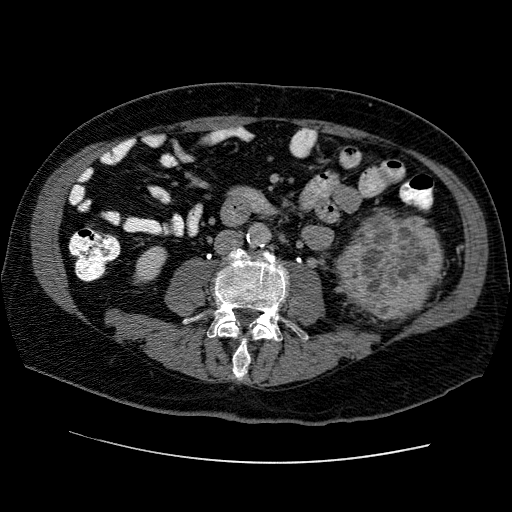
Picture 1: Contrast-enhanced CT (delayed phase), axial slice, soft-tissue window (W 450, L 110).
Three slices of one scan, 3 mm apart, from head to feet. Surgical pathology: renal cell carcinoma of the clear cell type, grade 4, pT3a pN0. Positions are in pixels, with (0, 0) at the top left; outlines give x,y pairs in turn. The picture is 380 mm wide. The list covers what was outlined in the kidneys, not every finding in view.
- Right kidney: 34 × 19 mm, averaging 145 HU; outline (153,247,159,247,164,249,166,252,166,258,157,277,145,282,133,283,133,276,138,257,143,252)
- Tumor in the left kidney: 83 × 73 mm, averaging 85 HU; outline (378,212,398,217,417,215,424,218,428,225,438,232,443,251,440,279,432,287,421,309,399,321,379,318,348,299,334,266,335,259,351,242,365,218)
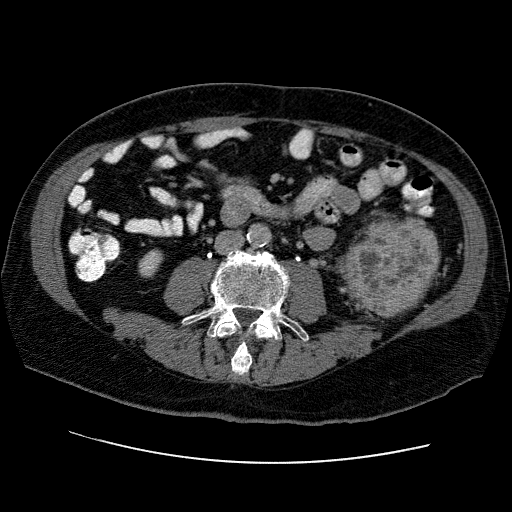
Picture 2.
- Right kidney: 24 × 15 mm, averaging 145 HU; outline (153,250,161,251,162,260,155,274,151,277,140,276,138,271,138,263,143,256)
- Tumor in the left kidney: 79 mm in long axis, about 90 HU; outline (409,216,420,218,436,235,440,252,437,272,416,306,394,316,383,317,363,307,350,295,339,271,338,261,350,246,363,239,365,227,373,220,383,217,397,220)
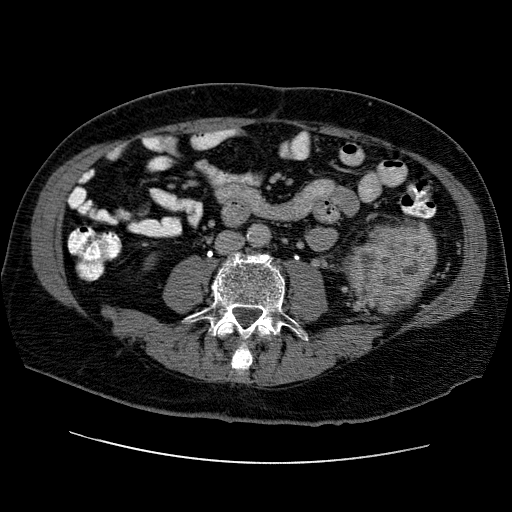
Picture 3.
- Right kidney: outline (153,255,155,259,153,265,148,269,144,269,144,264,147,259)
- Tumor in the left kidney: 75 × 61 mm, about 90 HU; outline (421,221,434,233,437,250,436,264,423,289,412,304,394,313,386,314,369,307,351,288,343,269,344,259,354,247,366,243,369,231,377,224)